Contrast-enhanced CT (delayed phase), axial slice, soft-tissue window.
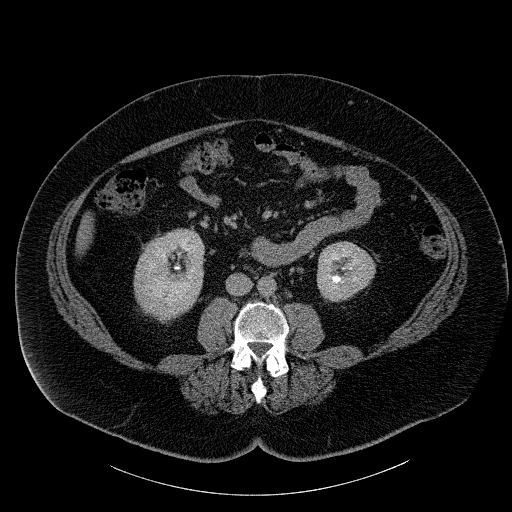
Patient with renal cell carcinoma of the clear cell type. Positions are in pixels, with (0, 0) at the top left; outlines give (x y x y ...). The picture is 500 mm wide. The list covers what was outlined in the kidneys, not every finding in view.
The right kidney is seen (9.6 cm in long axis); outline (176 228 190 229 199 235 204 246 202 286 190 309 174 319 161 322 144 314 135 299 135 267 144 244 153 237). The left kidney is seen (6.3 cm in long axis); outline (345 240 369 254 375 264 375 273 370 284 352 297 334 302 323 299 317 287 318 259 327 245).